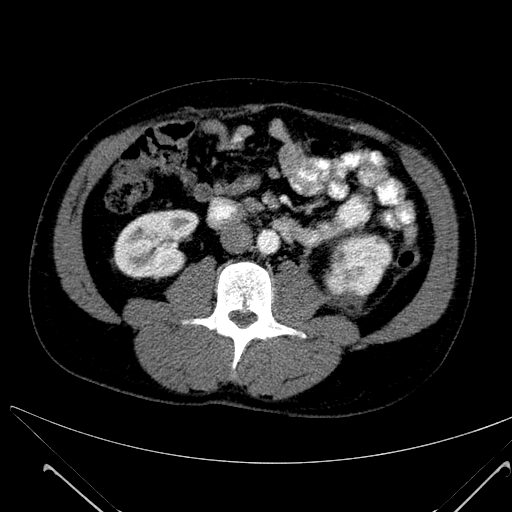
Picture 1: Contrast-enhanced CT, axial slice, soft-tissue window (W 300, L 70).
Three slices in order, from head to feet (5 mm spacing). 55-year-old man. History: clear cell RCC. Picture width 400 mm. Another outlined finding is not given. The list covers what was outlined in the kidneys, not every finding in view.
Right kidney: 76 mm in long axis. A cyst in the left kidney is seen (23 × 18 mm, about 25 HU). Left kidney: 61 × 47 mm.
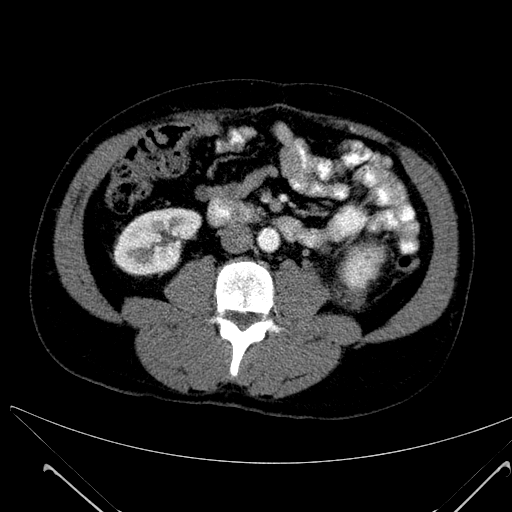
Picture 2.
The picture shows the right kidney, 77 mm in long axis. The picture shows a cyst in the left kidney, 20 × 14 mm, mean 20 HU. The picture shows the left kidney, 45 × 32 mm.
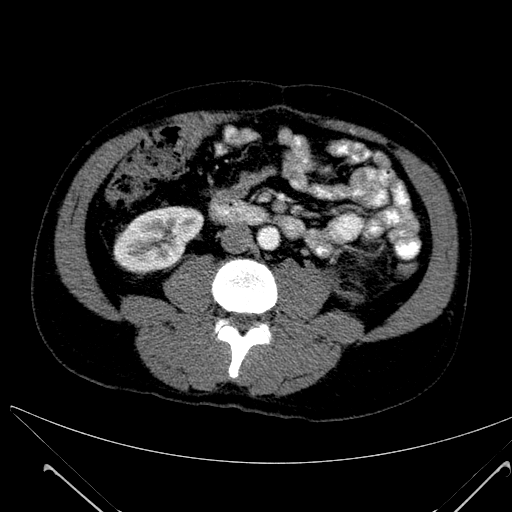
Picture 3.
Right kidney: 78 × 48 mm. The picture shows the outer part of the cyst in the left kidney, 11 mm in long axis.